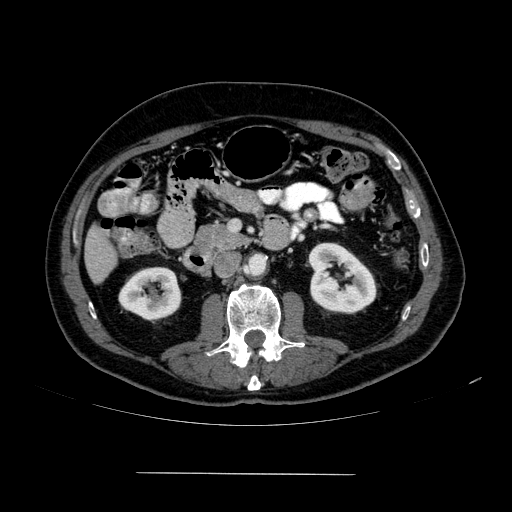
Contrast-enhanced CT, axial slice, soft-tissue window (W 400, L 90).
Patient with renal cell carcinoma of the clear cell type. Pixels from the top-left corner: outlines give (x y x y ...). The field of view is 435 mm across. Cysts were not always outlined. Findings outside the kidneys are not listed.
[{"finding": "right kidney", "details": "54 mm in long axis", "outline": "(144 268 168 268 176 276 181 295 175 312 162 318 147 320 125 310 119 303 118 294 132 275)"}, {"finding": "left kidney", "details": "68 × 51 mm", "outline": "(322 243 333 243 352 253 372 275 375 295 372 302 355 312 332 311 317 304 310 288 313 269 309 255 313 247)"}]